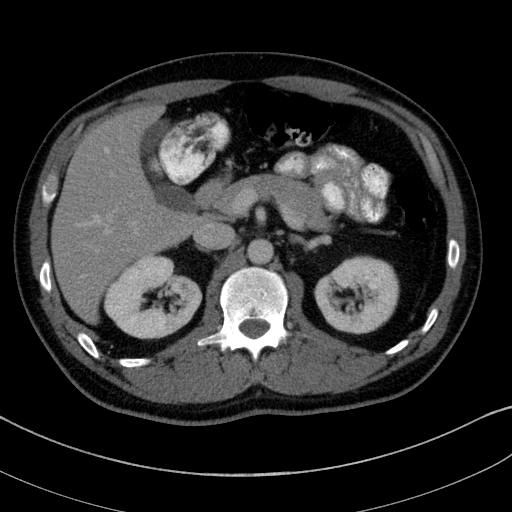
Venous-phase CT, axial slice, soft-tissue window, mean of 3 thin slices.
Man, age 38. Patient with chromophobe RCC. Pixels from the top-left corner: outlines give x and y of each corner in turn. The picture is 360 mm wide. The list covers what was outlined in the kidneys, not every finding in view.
| Finding | Details | Position |
|---|---|---|
| Right kidney | 71 × 58 mm | <outline>163 256 173 261 175 273 186 276 196 283 202 293 201 302 191 320 171 334 150 339 131 336 119 329 104 310 104 299 110 285 132 263 143 257</outline> |
| Left kidney | 60 × 52 mm | <outline>370 257 386 262 394 271 398 293 394 309 384 323 369 332 357 334 337 330 324 318 315 298 315 288 321 277 343 260</outline> |